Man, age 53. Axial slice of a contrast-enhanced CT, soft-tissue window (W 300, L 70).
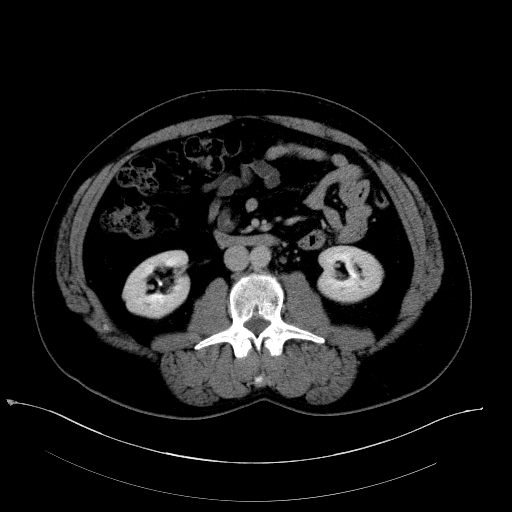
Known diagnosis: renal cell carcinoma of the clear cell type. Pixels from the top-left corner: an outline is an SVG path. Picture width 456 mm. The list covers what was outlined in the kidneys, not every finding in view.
[{"finding": "right kidney", "details": "7.3 × 5.2 cm", "outline": "M173 249L184 250L188 255V266L185 271L190 284L184 302L173 311L158 318L144 317L128 311L121 295L131 270L152 255Z"}, {"finding": "left kidney", "details": "6.3 × 5.3 cm", "outline": "M338 245L360 248L374 255L381 264L383 276L381 285L372 294L359 301L342 303L334 301L318 290V278L323 270L318 263V255L324 249Z"}]